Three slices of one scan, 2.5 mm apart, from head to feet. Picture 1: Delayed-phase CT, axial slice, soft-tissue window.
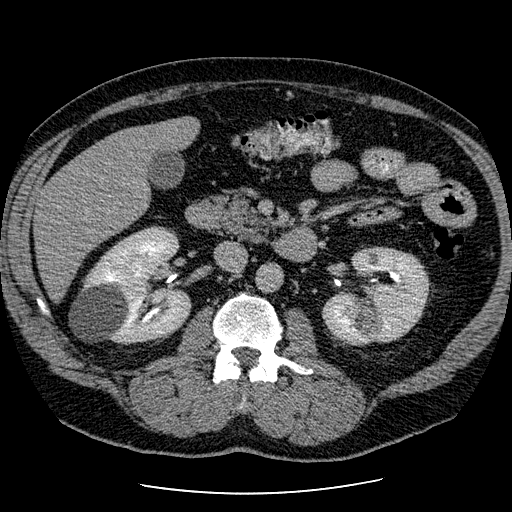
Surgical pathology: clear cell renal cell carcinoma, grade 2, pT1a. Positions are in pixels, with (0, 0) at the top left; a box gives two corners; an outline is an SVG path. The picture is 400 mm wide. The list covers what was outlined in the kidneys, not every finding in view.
FINDINGS:
1. Cyst in the middle part of the right kidney: 5.2 × 4.3 cm; outline M102 282H112L120 288L128 302L127 319L108 339L85 342L73 333L69 325L68 315L72 303L82 289Z.
2. Right kidney: outline M155 226L167 228L175 232L178 239L179 248L168 262L171 263L178 258L183 261V265L176 268L180 273L178 279L185 281V285L176 287L183 291L189 298L191 305L189 313L180 327L165 337L128 344L114 342L109 339L128 319L129 302L120 287L112 281H102L83 288L85 276L101 255L123 238L145 228Z.
3. The picture shows a tumor in the middle part of the left kidney, 2.6 cm in long axis; outline M365 307L376 308L383 322L381 331L370 336L361 334L355 329L351 322L353 314L357 310Z.
4. The picture shows a left renal cyst, 1.1 cm in long axis; outline M369 252L376 253L378 258L377 263L374 265L368 262Z.
5. Left kidney: 9.0 × 7.4 cm; outline M373 247H386L416 256L427 274L429 290L420 319L407 333L389 342L373 341L362 345H350L330 333L322 311L325 302L336 292L334 284L343 270L348 267V274L343 277L353 284L345 286L355 289L353 292L359 298L366 296L359 285L364 277L353 274L351 258L354 252Z.
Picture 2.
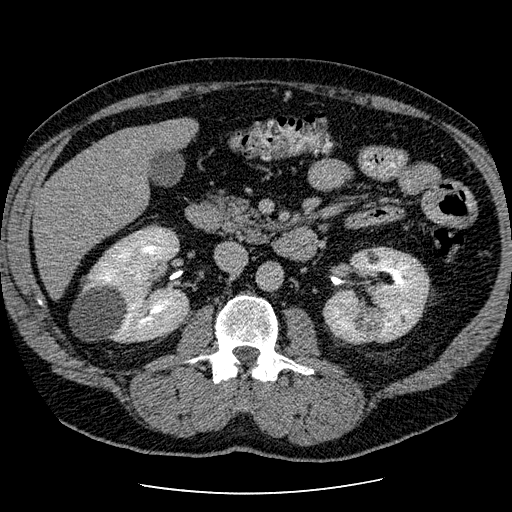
FINDINGS:
1. A cyst in the middle part of the right kidney is seen (5.0 × 4.2 cm); outline M100 283L115 286L127 303V313L120 328L108 338L85 341L77 336L69 324V315L79 294Z.
2. The right kidney is seen; outline M152 225L169 228L179 240L180 248L175 256L182 260L180 281L184 284L177 287L185 294L189 310L179 327L162 337L129 343L113 341L109 338L124 323L127 302L116 286L108 282L96 283L82 290L83 286L90 283L86 275L103 252L123 237Z.
3. Tumor in the middle part of the left kidney: 2.5 cm in long axis; outline M365 307H372L378 309L383 322V326L379 332L370 336H366L355 330L352 322V318L360 308Z.
4. A left renal cyst is seen (1.2 × 0.9 cm); outline M369 251L375 252L379 258L375 264H371L368 262L367 254Z.
5. Left kidney: 8.9 × 7.4 cm; outline M374 247H386L412 254L419 259L429 279L428 296L417 323L406 333L384 343L372 341L353 344L335 337L325 323L323 309L353 253Z.
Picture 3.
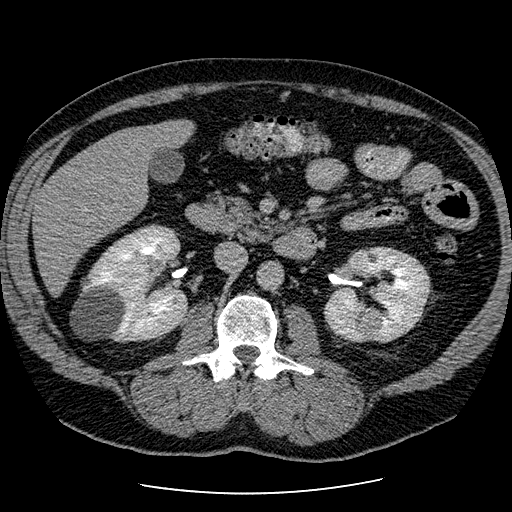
FINDINGS:
1. Cyst in the middle part of the right kidney: 4.8 × 4.1 cm; outline M107 284L117 290L125 301L126 310L119 329L107 338L85 340L74 332L70 323V312L82 292L92 286Z.
2. The picture shows the right kidney, 9.9 cm in long axis; outline M151 225L170 228L180 242L177 257L184 274L179 287L187 300L185 316L181 324L160 337L140 341H114L109 337L123 322L127 310L126 301L107 283L92 285L82 291V286L90 283L87 275L102 252L125 235Z.
3. A tumor in the middle part of the left kidney is seen (2.4 × 2.3 cm); outline M373 307L380 314L382 324L380 329L370 336H367L355 329L353 318L358 311Z.
4. The picture shows a left renal cyst, 1.0 × 0.8 cm; box x1=368 y1=252 x2=377 y2=262.
5. The picture shows the left kidney, 8.9 cm in long axis; outline M386 247L415 257L429 277L430 290L420 320L408 332L382 343L372 340L351 342L331 331L325 322V303L351 252Z.